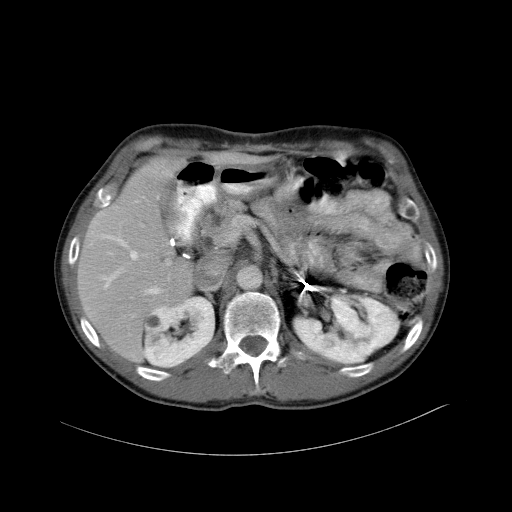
Picture 1: Venous-phase CT, axial slice, soft-tissue window (W 400, L 90).
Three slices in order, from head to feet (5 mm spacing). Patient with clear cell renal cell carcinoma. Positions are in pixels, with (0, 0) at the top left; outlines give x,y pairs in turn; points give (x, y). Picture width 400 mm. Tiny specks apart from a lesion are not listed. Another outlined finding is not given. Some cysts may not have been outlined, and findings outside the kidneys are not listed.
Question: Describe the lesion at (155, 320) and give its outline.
Answer: Cyst in the upper pole of the right kidney, 13 mm in long axis; outline (152,314,157,315,160,321,159,325,156,327,151,327,146,325,144,320,147,315).
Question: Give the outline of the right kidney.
Answer: Outline (195,296,209,300,213,307,215,322,208,344,189,358,169,368,148,363,144,354,145,325,156,328,161,322,157,315,149,313,157,307,175,305), 68 × 48 mm.
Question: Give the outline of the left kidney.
Answer: Outline (358,294,388,305,396,312,399,325,395,338,366,360,344,364,306,347,294,331,294,318,309,312,325,326,326,323,313,310,324,308,332,295), 84 × 55 mm.
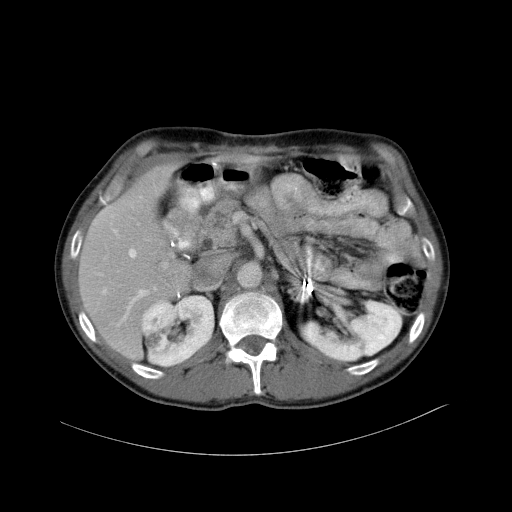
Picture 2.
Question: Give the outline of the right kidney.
Answer: Outline (191,295,200,295,210,300,214,324,204,346,174,365,164,367,149,362,146,347,158,347,162,338,155,332,144,336,141,327,143,312,161,300,175,303), 68 mm in long axis.
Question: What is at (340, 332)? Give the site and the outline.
Answer: Left kidney, 81 mm in long axis; outline (343,298,352,300,354,303,347,307,359,310,358,300,384,302,396,307,402,320,396,337,390,345,371,356,364,356,355,361,343,361,326,356,301,338,299,325,310,320,321,325,331,323,322,316,326,313,331,313,333,303).
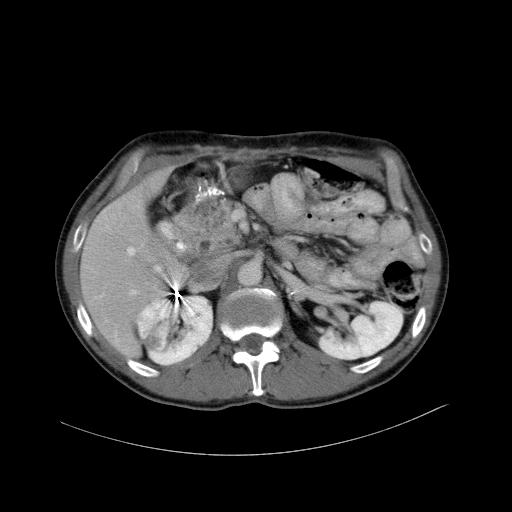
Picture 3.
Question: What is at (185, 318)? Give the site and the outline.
Answer: Right kidney, 65 × 52 mm; outline (187,296,203,296,210,302,212,309,212,327,204,345,189,357,169,365,157,364,150,360,146,348,154,350,161,347,163,338,159,332,155,331,142,340,138,330,137,314,154,300,166,299,176,302).
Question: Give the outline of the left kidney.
Answer: Outline (380,300,395,303,401,309,403,322,395,340,371,356,352,360,339,359,325,353,315,340,318,333,316,326,328,325,325,317,331,314,332,308,338,305,348,310,349,302), 72 × 46 mm.